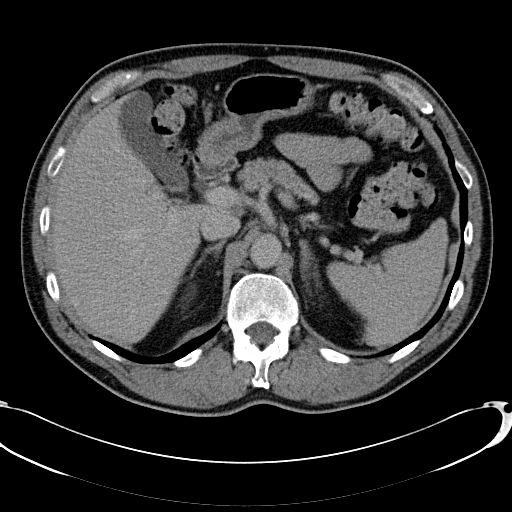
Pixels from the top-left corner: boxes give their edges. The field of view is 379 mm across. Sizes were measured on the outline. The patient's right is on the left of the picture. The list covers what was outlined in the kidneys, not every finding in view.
[{"finding": "right kidney", "box": "(left=183, top=291, right=194, bottom=300)"}]
Axial slice of a delayed-phase CT, soft-tissue window (W 360, L 60).